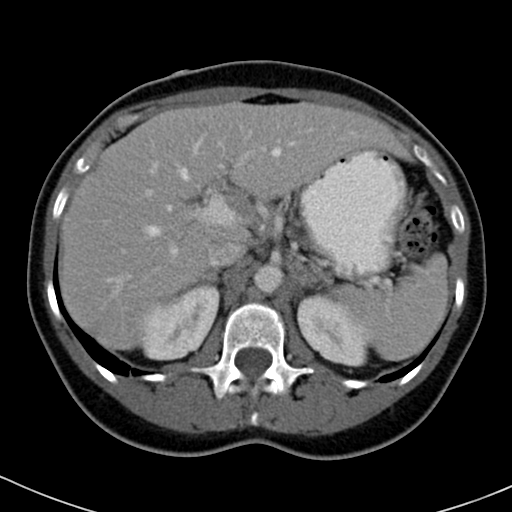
Picture 1: Venous-phase CT, axial slice, soft-tissue window (W 450, L 110).
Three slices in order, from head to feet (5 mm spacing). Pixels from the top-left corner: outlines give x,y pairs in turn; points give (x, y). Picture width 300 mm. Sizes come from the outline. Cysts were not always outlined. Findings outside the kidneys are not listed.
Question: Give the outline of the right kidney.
Answer: Outline (198,285,216,287,219,295,218,310,200,347,178,359,156,360,144,355,141,350,141,327,144,315,152,306,172,300,185,290), 58 × 36 mm, about 185 HU.
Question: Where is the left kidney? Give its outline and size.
Answer: Outline (313,294,324,294,347,306,366,329,369,349,365,364,358,366,336,364,313,350,304,339,297,321,298,304,302,298), 53 × 32 mm, about 185 HU.
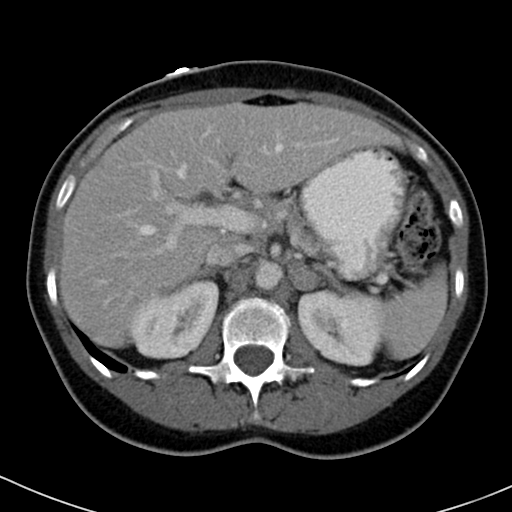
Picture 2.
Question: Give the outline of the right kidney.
Answer: Outline (193,281,213,281,218,287,218,302,213,320,197,347,186,355,172,359,153,359,137,351,130,337,129,323,141,303,152,297,172,292), 61 mm in long axis, about 185 HU.
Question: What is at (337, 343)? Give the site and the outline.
Answer: Left kidney, 57 × 47 mm, about 185 HU; outline (327,289,341,296,366,294,382,302,382,335,373,360,369,364,355,366,340,364,321,356,308,342,299,325,298,303,303,294).
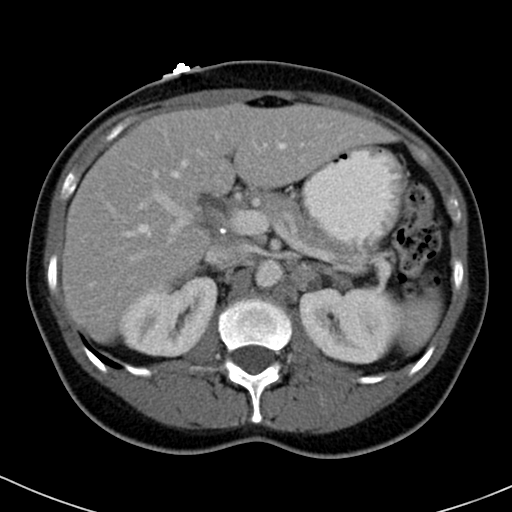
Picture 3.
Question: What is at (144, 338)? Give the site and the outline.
Answer: Right kidney, 65 mm in long axis, mean 180 HU; outline (197,276,213,279,216,286,213,314,199,341,190,350,177,356,153,356,133,350,124,343,119,329,120,317,128,303,152,288,178,287).
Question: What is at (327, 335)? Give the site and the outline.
Answer: Left kidney, 61 mm in long axis, mean 180 HU; outline (368,285,383,285,398,304,398,328,392,348,380,359,366,364,336,360,325,355,308,337,299,311,299,301,304,293,329,287,346,290).